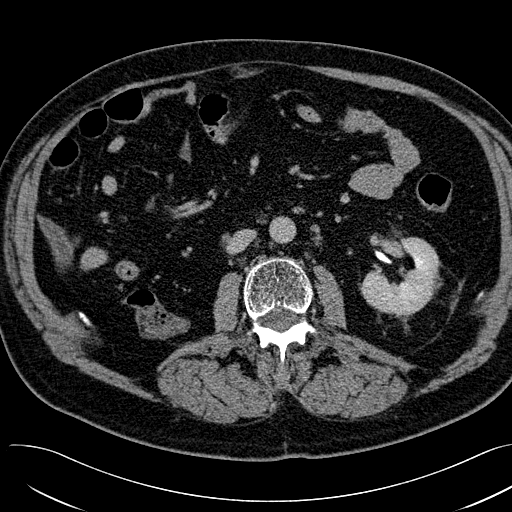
Picture 1: Axial slice of a delayed-phase CT, soft-tissue window (W 350, L 50).
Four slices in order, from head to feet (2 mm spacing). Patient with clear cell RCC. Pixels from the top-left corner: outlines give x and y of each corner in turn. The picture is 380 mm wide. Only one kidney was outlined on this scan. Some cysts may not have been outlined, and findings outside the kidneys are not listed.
FINDINGS:
1. The left kidney is seen; <outline>393 229 400 231 404 237 414 236 424 239 435 249 440 263 438 273 430 283 434 293 432 297 413 313 399 316 379 311 369 304 360 288 365 275 373 269 374 264 382 269 389 282 397 283 403 280 399 273 400 267 407 271 413 268 412 260 407 254 400 258 387 255 392 261 390 264 384 263 376 257 376 251 381 249 383 239 393 236</outline>.
2. The edge of the mass in the left kidney is seen (14 mm in long axis); <outline>438 274 442 279 442 283 435 292 431 287 431 284 435 275</outline>.
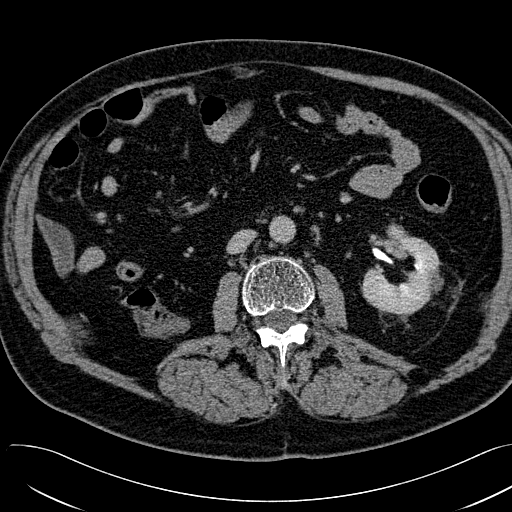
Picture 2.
FINDINGS:
1. Left kidney: <outline>392 224 401 226 411 236 423 239 435 250 440 262 439 270 431 274 428 288 432 295 421 308 406 315 379 311 367 302 361 288 365 274 376 264 383 268 388 281 396 284 404 280 402 271 414 269 414 260 409 255 399 259 388 255 393 261 392 264 374 256 378 249 384 251 380 244 387 237 387 229</outline>.
2. A mass in the left kidney is seen (17 mm in long axis); <outline>438 271 443 279 443 284 438 292 433 293 430 291 429 282 431 274</outline>.
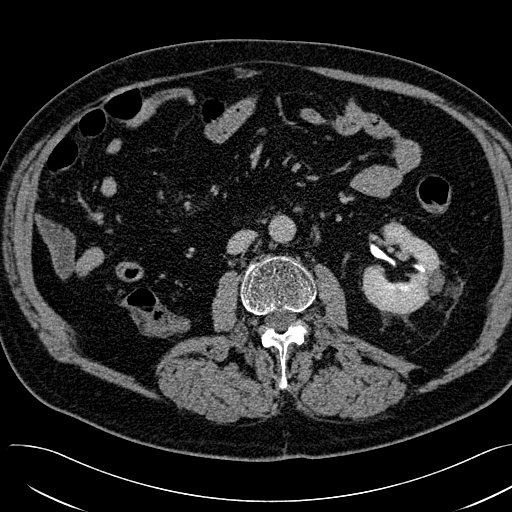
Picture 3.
FINDINGS:
1. The left kidney (part 1 of 2) is seen; <outline>378 247 396 262 396 265 393 267 386 262 375 258 372 252</outline>.
2. The picture shows the left kidney (part 2 of 2), <outline>391 222 403 225 435 250 440 261 439 268 430 271 426 277 428 299 406 314 380 310 368 300 362 288 364 271 372 265 381 265 391 282 407 281 406 274 415 272 412 266 416 262 410 256 402 261 379 244 379 239 383 237 383 226</outline>.
3. Mass in the left kidney: 20 mm in long axis; <outline>439 269 444 277 444 283 440 291 431 294 426 288 427 277 431 271</outline>.
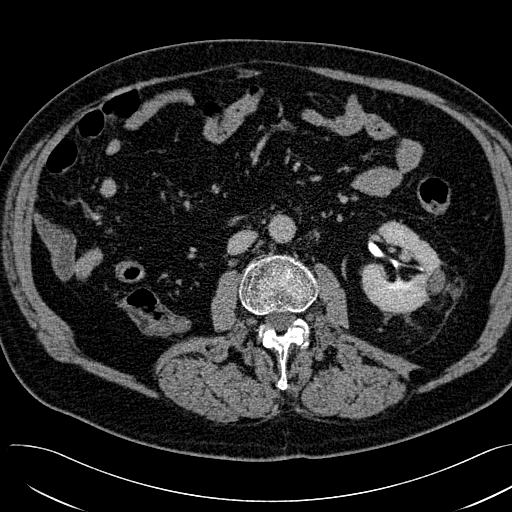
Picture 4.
FINDINGS:
1. The picture shows the left kidney (part 1 of 2), <outline>376 246 385 255 385 257 383 258 375 257 371 252</outline>.
2. The picture shows the left kidney (part 2 of 2), <outline>392 220 405 225 425 240 441 261 440 268 429 271 424 287 428 294 427 300 407 313 383 311 369 299 362 286 361 270 370 263 383 265 389 280 393 282 395 278 396 270 388 259 397 259 400 249 396 246 395 252 390 252 389 246 377 241 376 237 378 227</outline>.
3. The picture shows a mass in the left kidney, 20 mm in long axis; <outline>439 268 444 273 445 276 444 288 437 293 429 293 425 288 427 276 429 271</outline>.